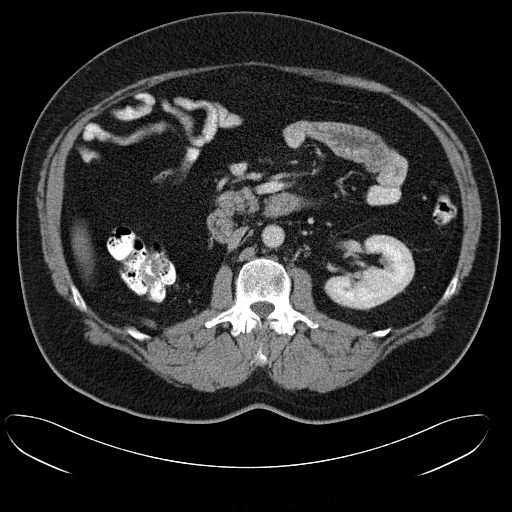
Picture 1: Contrast-enhanced CT (venous phase), axial slice, soft-tissue window.
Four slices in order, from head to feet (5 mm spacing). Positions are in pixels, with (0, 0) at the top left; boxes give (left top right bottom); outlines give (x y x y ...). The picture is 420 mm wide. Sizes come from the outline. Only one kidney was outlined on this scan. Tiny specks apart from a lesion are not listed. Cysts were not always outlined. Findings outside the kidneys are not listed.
The picture shows the left kidney, 78 × 53 mm; outline (372 235 393 237 410 250 414 265 410 282 402 292 383 303 368 309 351 308 336 303 325 291 326 280 342 274 336 269 352 273 360 269 354 262 355 255 368 265 382 267 379 254 360 251 364 240).
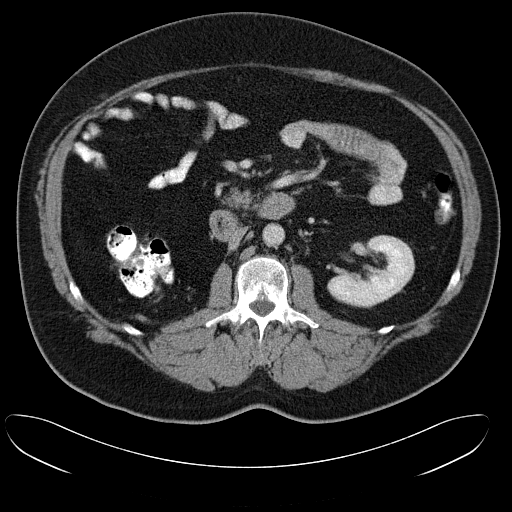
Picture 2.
Left kidney: outline (387 235 408 245 414 270 410 281 389 298 365 307 338 301 328 291 327 283 339 269 360 273 364 278 364 264 380 269 386 264 381 253 360 254 370 238).
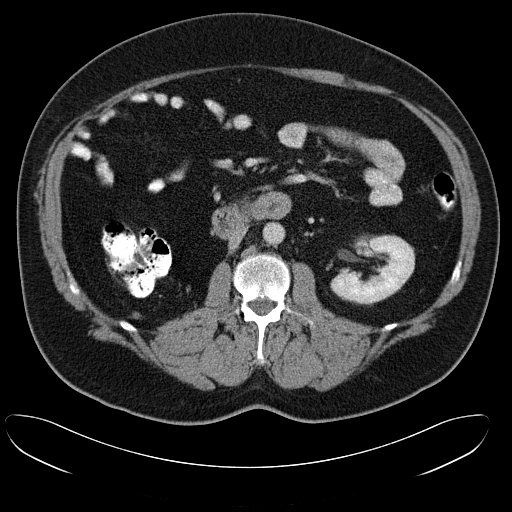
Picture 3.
The left kidney (part 1 of 2) is seen (8 × 4 mm); box (348 256 357 260). Left kidney (part 2 of 2): outline (394 235 406 240 413 248 414 267 410 277 397 292 377 302 356 303 337 296 330 286 332 279 341 269 348 268 360 272 360 278 364 280 370 275 377 273 375 268 385 264 382 254 379 256 368 256 358 254 356 242 361 236).
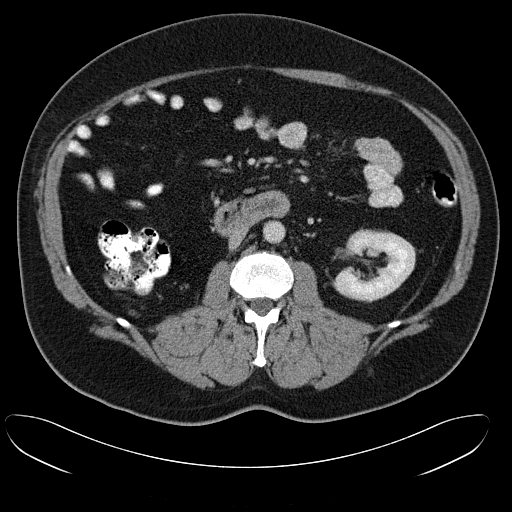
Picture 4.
The left kidney is seen (73 × 58 mm); outline (358 230 391 232 409 241 415 252 414 266 407 279 392 293 369 302 338 293 332 283 343 268 352 267 366 279 371 273 376 274 377 268 387 263 387 255 383 251 375 256 368 255 364 250 361 255 347 256 347 241 350 235).